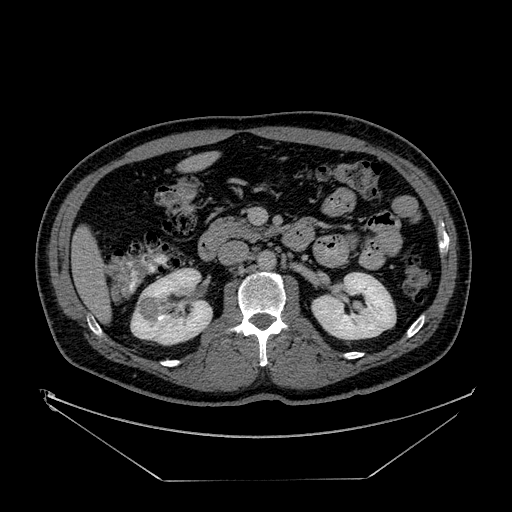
Picture 1: Contrast-enhanced CT, axial slice, soft-tissue window (W 400, L 90).
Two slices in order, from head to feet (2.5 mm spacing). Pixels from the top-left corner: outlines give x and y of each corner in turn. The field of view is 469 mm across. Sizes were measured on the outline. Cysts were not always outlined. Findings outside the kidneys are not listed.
- Region outlined for the mass in the middle part of the right kidney: <outline>154 296 159 299 160 311 156 320 148 321 138 313 137 305 140 297</outline>
- Right kidney: 8.4 cm in long axis; <outline>197 269 205 287 203 298 212 308 212 317 206 328 187 341 173 345 162 345 134 336 130 322 137 302 137 312 148 321 156 320 161 312 161 301 157 296 144 295 138 300 143 289 175 270</outline>
- Left kidney: 8.0 × 6.4 cm; <outline>362 272 377 278 386 287 395 305 396 320 394 327 377 336 344 340 324 330 314 317 311 302 327 292 329 286 341 281 346 274</outline>
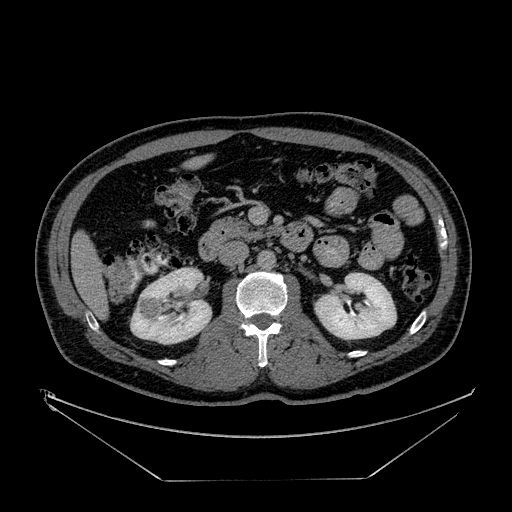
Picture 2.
- Region outlined for the mass in the middle part of the right kidney: <outline>154 296 160 302 160 312 157 318 149 320 143 318 139 313 138 303 143 297</outline>
- Right kidney: 8.5 × 6.3 cm; <outline>192 267 199 269 203 275 206 289 203 298 210 305 212 312 210 322 201 332 187 340 169 345 145 340 134 336 130 330 129 324 138 297 143 289 157 278 175 269</outline>
- Left kidney: 7.8 × 6.4 cm; <outline>360 272 376 278 390 292 395 305 396 320 393 327 377 336 345 340 328 332 319 323 314 313 313 303 320 295 327 292 328 287 342 282 346 274</outline>
Tissue diagnosis of the mass in the middle part of the right kidney: clear cell RCC.